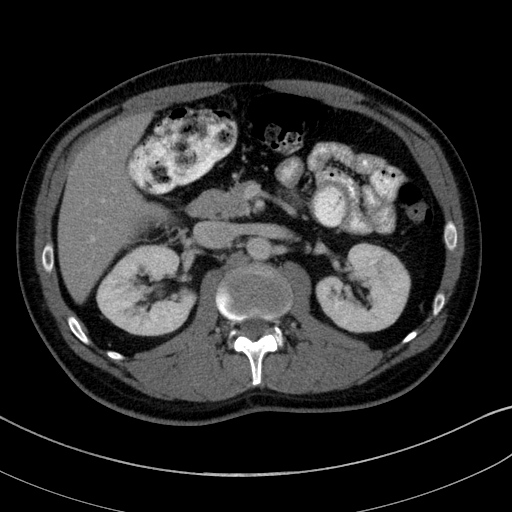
Picture 1: Axial slice of a venous-phase CT, soft-tissue window, mean of 3 thin slices.
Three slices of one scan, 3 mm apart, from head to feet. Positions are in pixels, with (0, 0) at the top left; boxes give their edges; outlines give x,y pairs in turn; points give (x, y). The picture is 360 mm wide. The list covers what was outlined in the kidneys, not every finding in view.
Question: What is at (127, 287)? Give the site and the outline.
Answer: Right kidney, 71 × 65 mm; outline (148,244,163,244,171,248,179,258,177,273,181,282,176,278,163,279,166,294,185,286,195,292,196,297,187,319,177,330,156,336,134,335,120,329,102,316,96,300,102,279,115,263,133,248).
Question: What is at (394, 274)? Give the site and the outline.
Answer: Left kidney, 68 × 63 mm; outline (368,243,383,247,402,262,409,275,410,287,404,306,394,323,378,331,357,333,343,329,324,314,317,299,316,287,322,278,336,275,349,285,359,302,367,304,368,289,350,279,342,270,351,247).
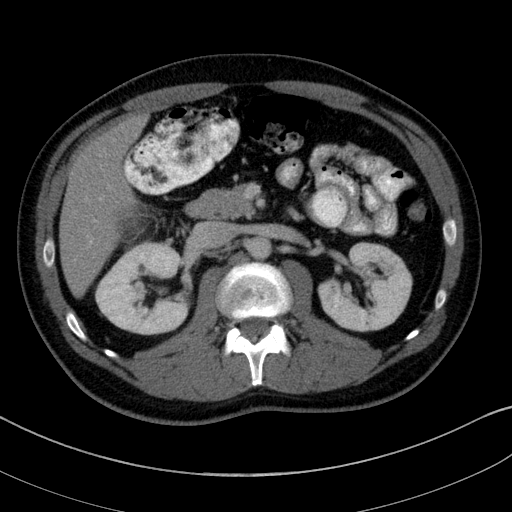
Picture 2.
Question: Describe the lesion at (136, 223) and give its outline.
Answer: Edge of the right renal mass, 14 × 9 mm; outline (133,214,137,214,140,218,138,224,142,230,138,233,137,231,128,224,127,220,128,216).
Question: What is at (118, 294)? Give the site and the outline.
Answer: Right kidney, 70 × 65 mm; outline (146,241,162,242,171,245,178,253,181,264,176,274,171,278,158,281,145,275,142,277,143,282,164,286,171,294,183,290,190,302,185,320,176,330,154,335,136,334,120,329,100,314,95,299,95,290,100,279,118,257,130,247).
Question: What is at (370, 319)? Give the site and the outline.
Answer: Left kidney, 68 mm in long axis; outline (366,242,383,245,398,255,410,273,412,284,409,298,394,322,379,330,361,332,340,326,325,314,318,288,324,280,333,277,341,284,349,284,359,305,370,304,363,278,349,267,351,246).
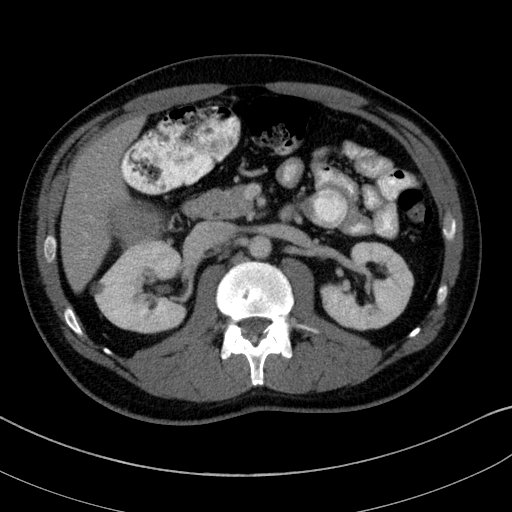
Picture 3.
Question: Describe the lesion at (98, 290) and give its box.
Answer: Right renal cyst, 10 mm in long axis; box (left=91, top=282, right=103, bottom=294).
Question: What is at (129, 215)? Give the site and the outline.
Answer: Outer part of the right renal mass, 38 mm in long axis; outline (134,202,148,205,160,212,163,228,157,239,126,246,122,244,122,240,112,225,113,209).
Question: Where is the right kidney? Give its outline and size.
Answer: Outline (156,240,171,244,180,256,180,272,166,281,158,280,155,284,170,285,171,290,166,295,181,296,186,309,182,322,173,329,145,334,122,329,101,315,94,297,104,287,98,280,125,247), 70 × 64 mm.
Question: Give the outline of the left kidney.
Answer: Outline (360,242,387,245,403,258,413,276,409,300,401,314,376,329,357,330,341,325,327,315,320,292,321,286,328,283,346,282,358,304,372,301,370,279,383,278,385,273,383,268,372,261,366,263,368,275,349,268,352,247).